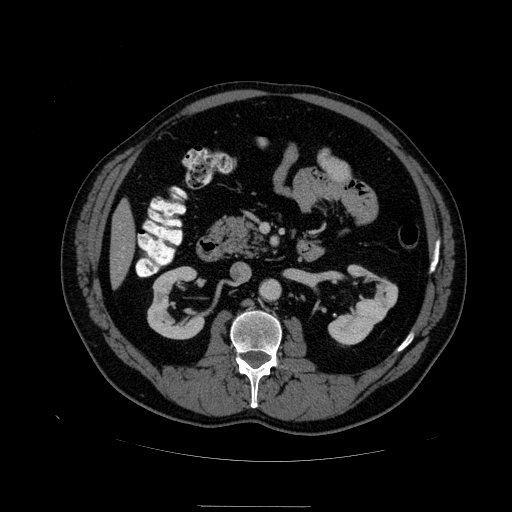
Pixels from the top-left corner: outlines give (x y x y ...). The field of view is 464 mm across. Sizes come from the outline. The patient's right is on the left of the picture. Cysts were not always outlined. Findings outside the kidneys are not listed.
- Right kidney: mean 150 HU; outline (177 267 190 267 196 272 194 279 173 286 168 298 175 303 175 307 169 306 167 311 177 322 186 316 184 311 186 308 201 311 204 315 204 325 199 333 190 338 167 338 156 333 147 322 147 310 153 298 152 285 156 277 164 272)
- Left kidney: about 155 HU; outline (356 264 395 283 398 292 396 303 366 338 358 343 345 345 338 343 328 332 328 324 334 319 333 313 341 315 349 311 349 307 354 306 358 295 371 298 376 289 375 281 363 282 362 276 355 279 357 284 353 285 347 267)
Axial slice of a contrast-enhanced CT, soft-tissue window (W 450, L 110).